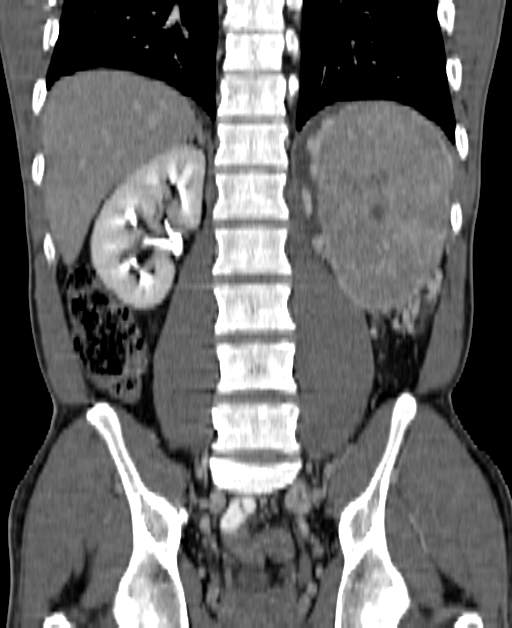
Contrast-enhanced CT, coronal reformat, soft-tissue window (W 450, L 110).
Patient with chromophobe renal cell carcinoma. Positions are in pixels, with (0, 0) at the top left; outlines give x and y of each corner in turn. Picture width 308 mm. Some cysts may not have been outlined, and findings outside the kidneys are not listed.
Right kidney: 10.6 × 5.6 cm; <outline>173 145 194 145 202 151 206 165 200 222 197 227 184 230 177 236 173 256 175 272 166 297 153 308 129 308 103 287 92 267 90 240 93 225 103 200 125 176 149 156</outline>. The region outlined for the tumor in the left kidney is seen; <outline>355 100 390 100 408 106 441 130 453 160 454 178 446 206 446 233 438 267 433 277 404 307 386 313 372 313 356 307 339 287 332 266 319 252 320 229 314 207 315 186 310 172 312 157 308 145 325 116 333 113 336 106 348 105</outline>.